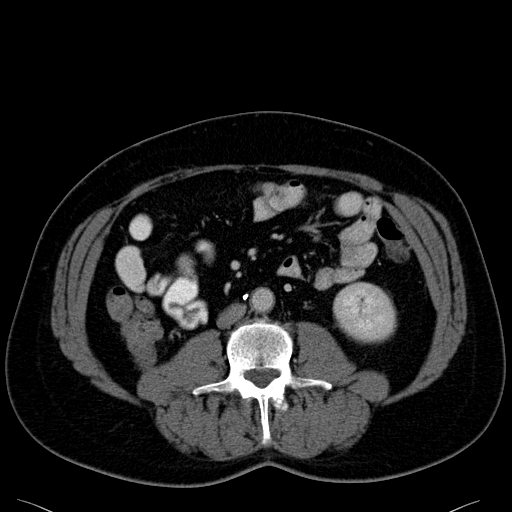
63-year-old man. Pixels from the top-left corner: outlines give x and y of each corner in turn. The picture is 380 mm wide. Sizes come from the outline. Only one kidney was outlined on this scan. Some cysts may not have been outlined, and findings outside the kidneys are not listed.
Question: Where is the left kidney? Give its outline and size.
Answer: <outline>367 282 380 287 389 295 396 311 397 324 387 340 376 344 362 344 348 338 336 325 332 303 335 294 346 285</outline>, 5.2 × 4.4 cm, mean 165 HU.
Venous-phase CT, axial slice, soft-tissue window (W 450, L 110).